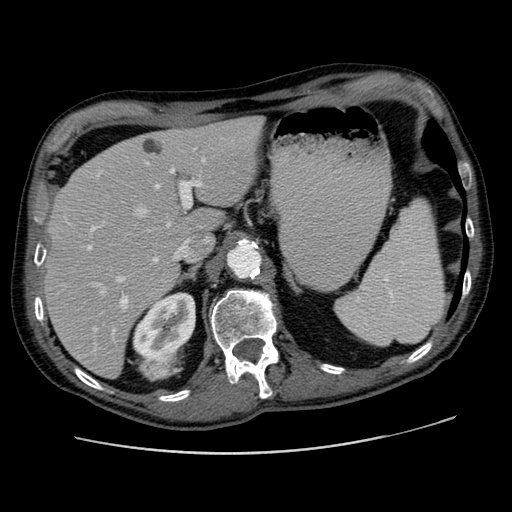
Picture 1: Contrast-enhanced CT, axial slice, soft-tissue window.
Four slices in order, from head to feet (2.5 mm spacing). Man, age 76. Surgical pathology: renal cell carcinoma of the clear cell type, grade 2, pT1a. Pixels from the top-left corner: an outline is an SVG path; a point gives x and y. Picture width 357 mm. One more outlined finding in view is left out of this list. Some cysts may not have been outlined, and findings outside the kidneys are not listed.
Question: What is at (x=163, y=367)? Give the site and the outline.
Answer: Edge of the mass in the middle part of the right kidney, 32 × 19 mm; outline M162 352L178 353L182 361L180 368L165 379L149 381L143 377L138 369L141 360L147 356Z.
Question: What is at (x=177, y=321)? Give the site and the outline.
Answer: Right kidney, 56 mm in long axis; outline M177 293H186L193 297L196 315L195 327L189 340L178 352L163 351L143 358L134 352L132 344L134 329L156 301Z.
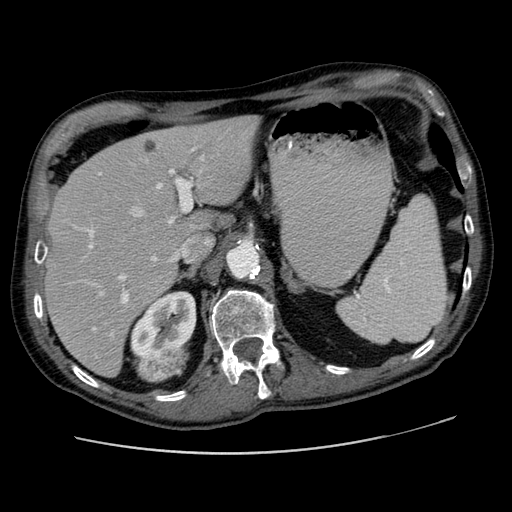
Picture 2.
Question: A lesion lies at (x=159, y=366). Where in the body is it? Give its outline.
Answer: Mass in the middle part of the right kidney, 40 × 24 mm; outline M163 345L186 347L189 356L180 374L164 381L148 382L140 379L135 370L141 356Z.
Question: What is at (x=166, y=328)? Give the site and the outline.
Answer: Right kidney, 59 mm in long axis; outline M173 291H187L193 296L196 323L184 346L166 343L139 358L132 354L130 348L131 331L149 305Z.
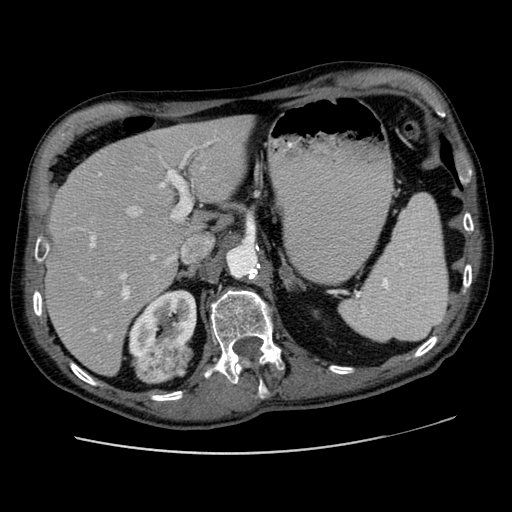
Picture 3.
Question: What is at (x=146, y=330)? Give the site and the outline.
Answer: Right kidney, 60 × 38 mm; outline M168 291H188L195 300L196 323L187 344L162 340L132 357L128 345L134 319L148 303Z.
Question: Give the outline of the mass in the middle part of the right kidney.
Answer: Outline M169 340L185 344L193 352L183 375L150 384L140 380L135 374L134 357L149 346Z, 44 × 27 mm.
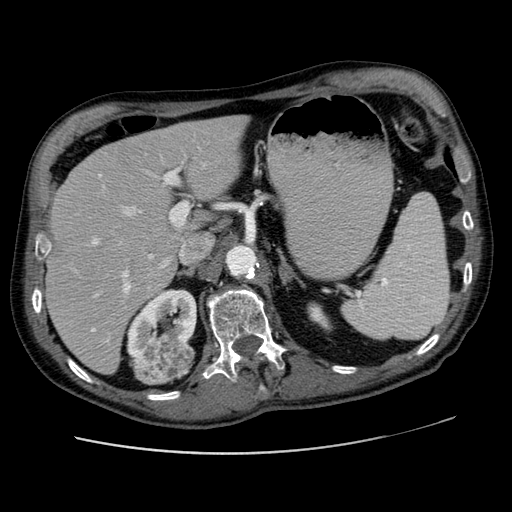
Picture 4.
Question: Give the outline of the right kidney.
Answer: Outline M162 291H188L196 304V324L188 343L170 335L160 336L146 342L137 355L130 358L126 345L132 318L146 302Z, 62 mm in long axis.
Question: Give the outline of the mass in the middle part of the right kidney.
Answer: Outline M165 336L178 338L195 352L193 364L181 378L150 385L134 377L131 359L149 341Z, 46 × 32 mm.
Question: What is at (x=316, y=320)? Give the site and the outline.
Answer: Left kidney, 25 mm in long axis; outline M309 301H315L322 305L330 319L332 327L331 330L327 331L311 321L307 312V305Z.